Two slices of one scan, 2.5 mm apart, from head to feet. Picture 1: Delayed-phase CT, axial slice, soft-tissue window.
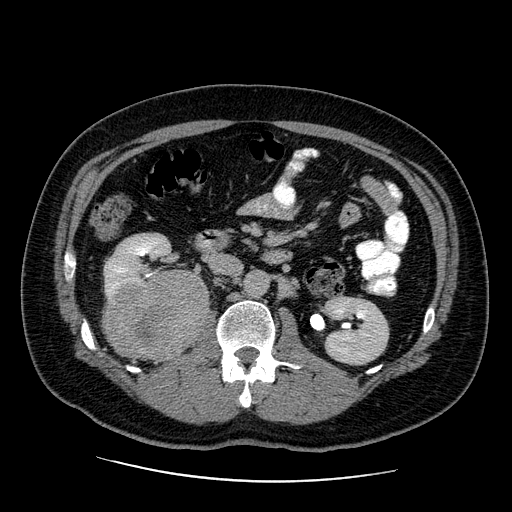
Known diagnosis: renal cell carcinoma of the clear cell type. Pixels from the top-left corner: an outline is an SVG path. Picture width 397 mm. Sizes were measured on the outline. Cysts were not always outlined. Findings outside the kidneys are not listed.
The right kidney is seen; outline M157 232L165 235L173 251L179 255L178 262L184 264L186 269L163 270L145 280L134 276L121 280L105 298L104 260L115 246L136 233Z. Region outlined for the mass in the right kidney: outline M169 270H189L200 276L208 291L209 309L197 338L181 354L160 362L131 359L115 352L105 339L101 325L104 303L120 281L134 277L145 280Z. The left kidney is seen (5.9 cm in long axis); outline M334 297L367 300L387 321L389 336L382 354L368 363L349 365L335 360L326 352V337L340 325L339 321H331L323 311L326 302Z.
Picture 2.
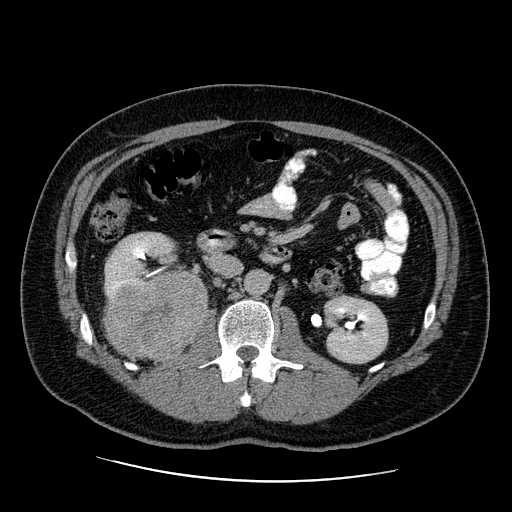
The picture shows the right kidney, outline M135 232H161L177 242L179 263L190 271L172 269L147 280L133 278L124 280L117 286L112 297L106 298L104 293V262L108 252L121 239Z. The region outlined for the mass in the right kidney is seen; outline M171 270L188 271L201 279L207 294L206 316L194 339L176 357L162 361L129 358L118 353L106 339L102 321L106 299L112 297L122 282L133 279L148 281Z. The picture shows the left kidney, 5.8 × 5.2 cm; outline M341 295L369 301L386 319L388 339L385 348L365 363L341 361L328 351L326 340L331 330L324 324L323 309L328 301Z.